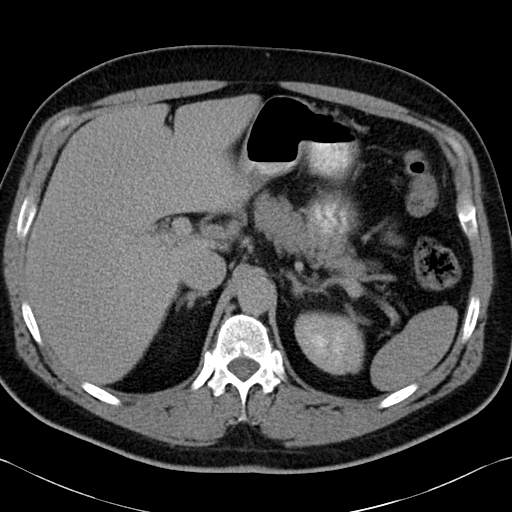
Picture 1: Contrast-enhanced CT (delayed phase), axial slice, soft-tissue window (W 350, L 50).
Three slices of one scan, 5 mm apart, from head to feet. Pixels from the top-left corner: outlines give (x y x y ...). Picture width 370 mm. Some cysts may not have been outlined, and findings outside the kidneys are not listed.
FINDINGS: The picture shows the left kidney, 6.0 cm in long axis, mean 80 HU; outline (319 310 345 314 354 318 362 332 364 345 363 358 359 372 335 375 324 371 308 360 295 335 295 323 299 313).
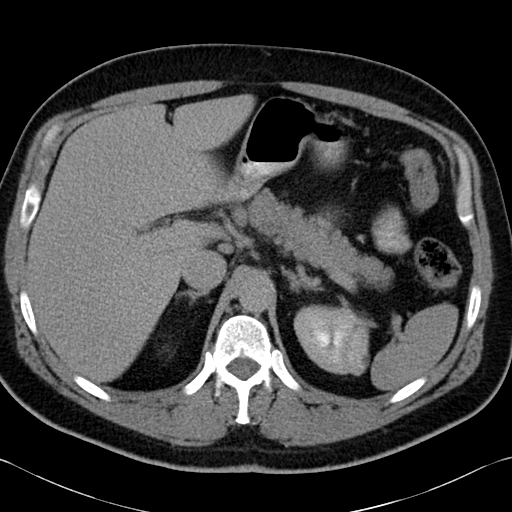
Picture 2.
FINDINGS: The picture shows the left kidney, 6.5 × 4.8 cm, mean 85 HU; outline (312 304 348 307 369 321 367 364 363 373 358 375 335 374 308 358 294 328 294 319 301 307).
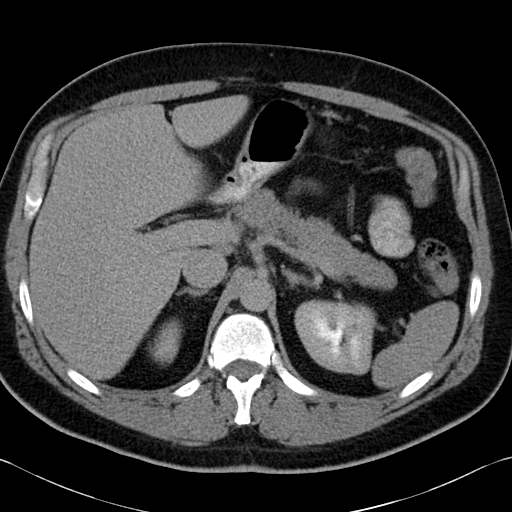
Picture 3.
FINDINGS:
1. Right kidney: 3.4 cm in long axis, mean 45 HU; outline (175 319 179 321 182 329 179 348 171 362 162 364 150 355 149 346 153 344 161 325).
2. Left kidney: 6.9 × 5.7 cm; outline (313 299 361 303 373 309 376 324 372 337 371 363 366 373 358 375 335 372 314 362 302 344 295 327 295 312 300 303).